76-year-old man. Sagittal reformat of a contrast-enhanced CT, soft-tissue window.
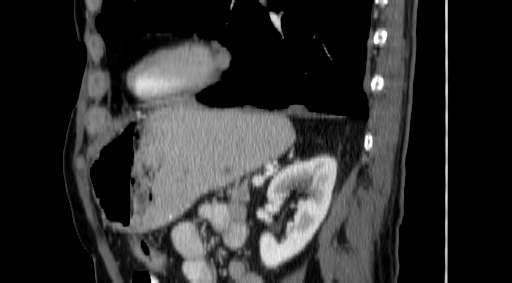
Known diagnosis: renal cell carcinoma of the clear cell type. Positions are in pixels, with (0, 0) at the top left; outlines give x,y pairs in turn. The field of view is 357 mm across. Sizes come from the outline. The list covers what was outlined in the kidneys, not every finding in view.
- Left kidney: outline (318,154,331,155,337,162,337,170,325,217,308,242,294,256,272,268,267,267,260,256,260,237,263,233,270,233,276,239,283,239,297,204,305,194,302,189,292,189,278,207,267,199,271,180,277,172,296,161)